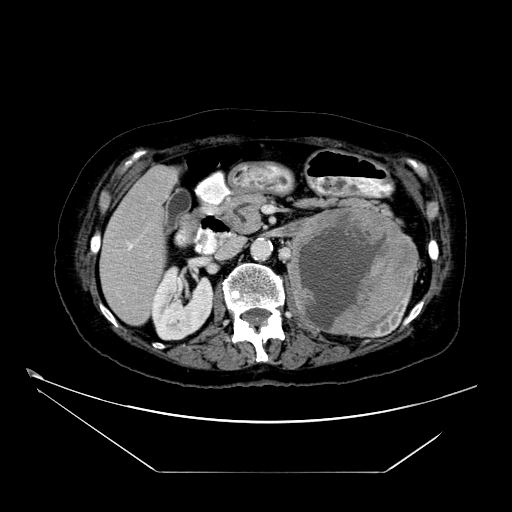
Picture 1: Axial slice of a contrast-enhanced CT, soft-tissue window.
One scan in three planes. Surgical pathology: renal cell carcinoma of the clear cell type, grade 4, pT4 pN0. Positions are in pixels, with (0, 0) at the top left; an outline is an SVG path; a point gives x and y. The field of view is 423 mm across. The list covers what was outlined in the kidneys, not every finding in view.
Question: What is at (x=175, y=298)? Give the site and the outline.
Answer: Right kidney, 63 mm in long axis; outline M176 266L185 275L190 291L196 286V279L206 277L210 281L212 292L211 310L198 329L182 339H161L155 329L152 310L153 297L165 271Z.
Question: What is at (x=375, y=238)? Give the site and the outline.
Answer: Region outlined for the tumor in the left kidney; outline M359 200L377 206L395 222L413 244L418 256L408 300L400 310L384 320L372 337L335 334L302 323L298 318L288 271V263L293 254L292 241L304 219Z.
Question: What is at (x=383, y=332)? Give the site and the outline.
Answer: Left kidney; outline M407 302L403 315L397 328L385 335L376 336L384 320L390 315L400 310Z.
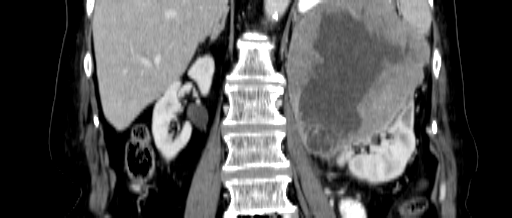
Picture 2: Coronal reformat of a contrast-enhanced CT, soft-tissue window (W 300, L 70).
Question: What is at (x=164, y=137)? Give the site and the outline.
Answer: Right kidney (part 1 of 2), 66 × 33 mm; outline M174 82H180L183 86L190 90L183 98L182 108L172 122L171 128L175 132L184 121H190L191 135L184 147L172 159H164L153 138V110L155 103L167 87Z.
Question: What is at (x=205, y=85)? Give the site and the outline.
Answer: Right kidney (part 2 of 2), 35 mm in long axis; outline M202 55H209L212 58L214 69L209 90L206 96H203L199 93L196 84L189 77L188 71L196 58Z.
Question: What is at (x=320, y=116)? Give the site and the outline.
Answer: Region outlined for the tumor in the left kidney; outline M324 3H378L393 10L408 34L406 47L425 61L421 81L413 91L411 108L400 112L387 129L350 146L335 159H323L309 153L304 148L290 102L285 65L292 28L303 15Z.
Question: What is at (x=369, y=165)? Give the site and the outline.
Answer: Left kidney; outline M413 107L416 149L402 174L381 184H372L351 174L346 158L342 156L350 146L388 129L400 112Z.
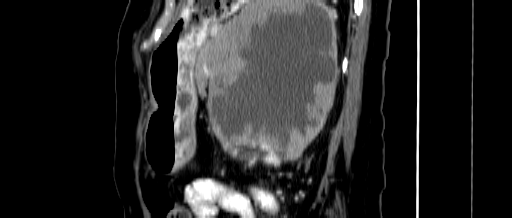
Picture 3: Contrast-enhanced CT, sagittal reformat, soft-tissue window.
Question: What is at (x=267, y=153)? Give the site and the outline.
Answer: Left kidney; outline M263 151H270L273 152L266 156L261 153L260 156L255 159H252L249 155L252 154H260Z.
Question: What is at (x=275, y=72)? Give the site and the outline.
Answer: Region outlined for the tumor in the left kidney; outline M318 3L328 6L336 15L339 74L332 105L319 132L296 159H281L270 150L251 154L248 159L230 153L222 147L210 129L207 107L209 79L198 59L212 28L238 14L246 6Z.